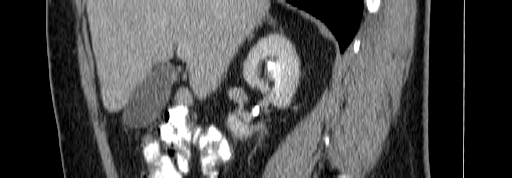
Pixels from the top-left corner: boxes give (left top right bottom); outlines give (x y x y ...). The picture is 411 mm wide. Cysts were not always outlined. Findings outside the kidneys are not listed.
[{"finding": "right kidney (part 1 of 2)", "details": "10 × 3 mm", "box": "(243 91 247 102)"}, {"finding": "right kidney (part 2 of 2)", "outline": "(275 31 288 38 296 50 301 73 290 104 285 108 270 105 267 111 259 114 254 110 252 123 255 125 262 119 264 129 240 140 227 127 227 116 231 112 250 112 263 97 259 91 252 89 244 79 243 63 254 44)"}]
Contrast-enhanced CT (delayed phase), sagittal reformat, soft-tissue window (W 350, L 50).